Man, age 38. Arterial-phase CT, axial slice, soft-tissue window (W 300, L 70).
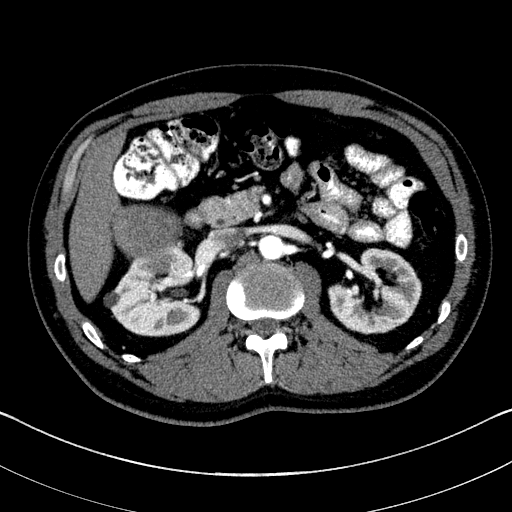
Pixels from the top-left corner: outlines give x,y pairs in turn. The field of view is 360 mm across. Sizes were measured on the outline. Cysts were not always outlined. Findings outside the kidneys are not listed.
The outer part of the tumor in the right kidney is seen (5.1 × 4.0 cm); outline (130,205,162,207,175,213,180,219,180,243,169,254,156,259,129,258,114,240,114,216,118,210). Right kidney: 7.0 cm in long axis; outline (180,246,194,264,195,276,183,287,198,309,197,320,189,329,170,335,149,336,131,332,112,313,110,308,120,298,113,290,133,259,156,260). Left kidney: outline (371,248,393,252,410,263,419,280,420,293,412,314,404,322,385,332,365,333,350,329,337,319,332,310,328,291,335,285,348,288,354,297,361,300,367,310,380,307,382,288,385,286,394,285,395,275,380,267,373,273,364,271,362,255).